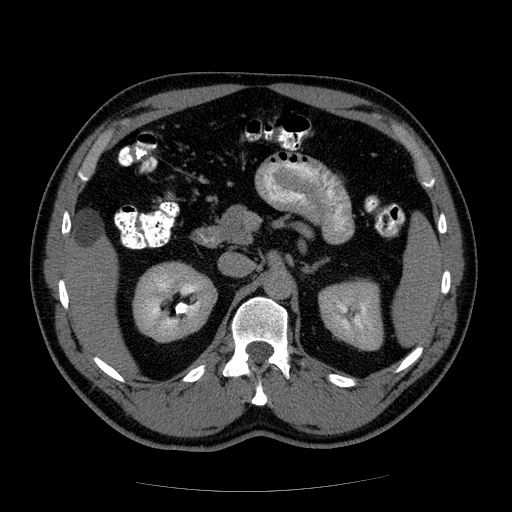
Picture 1: Delayed-phase CT, axial slice, soft-tissue window (W 450, L 110).
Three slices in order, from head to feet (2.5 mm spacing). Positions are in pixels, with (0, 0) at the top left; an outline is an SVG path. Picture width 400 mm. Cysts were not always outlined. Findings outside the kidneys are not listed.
[{"finding": "right kidney", "details": "70 × 61 mm", "outline": "M179 260L211 279L216 288L217 299L205 324L198 330L183 338L161 343L141 333L135 325L132 305L134 290L138 278L152 266L166 261Z"}, {"finding": "left kidney", "details": "65 mm in long axis", "outline": "M355 277H368L378 283L384 335L381 347L374 350H361L332 336L325 327L318 301V293L325 286Z"}]
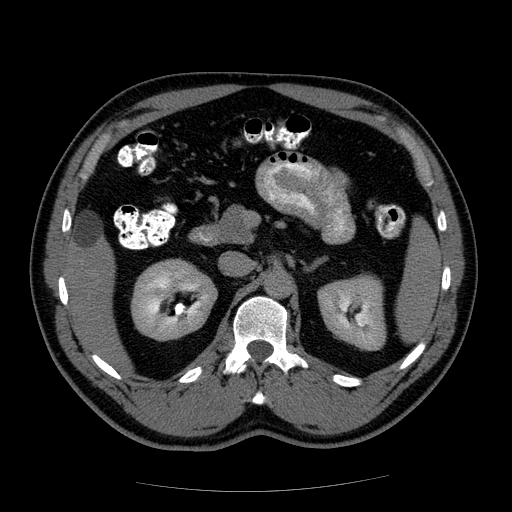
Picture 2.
[{"finding": "right kidney", "details": "71 × 62 mm", "outline": "M180 258L194 264L211 278L217 290V298L202 327L178 339L157 341L140 333L134 326L131 312L133 286L136 277L152 264L165 259Z"}, {"finding": "left kidney", "details": "68 × 58 mm", "outline": "M362 273L377 276L383 287L386 337L383 347L376 350H363L333 337L326 327L319 307L317 293L321 286Z"}]
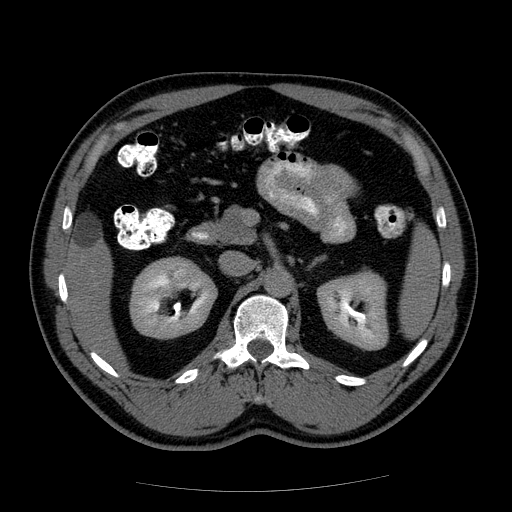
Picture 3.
[{"finding": "right kidney", "details": "72 × 63 mm", "outline": "M179 256L193 261L210 276L217 289V297L204 324L197 329L165 340L143 335L133 327L130 314L133 280L152 262Z"}, {"finding": "left kidney", "details": "70 mm in long axis", "outline": "M364 269L382 277L386 285L388 338L386 345L378 349L364 350L335 337L323 319L317 298L318 287L329 280Z"}]